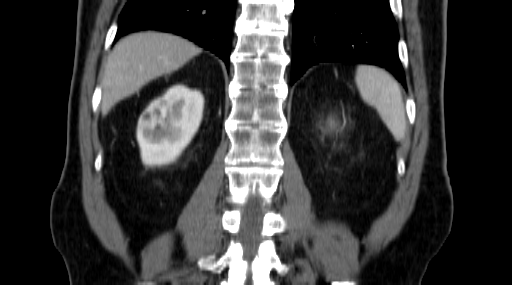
Contrast-enhanced CT, coronal reformat, soft-tissue window (W 400, L 90).
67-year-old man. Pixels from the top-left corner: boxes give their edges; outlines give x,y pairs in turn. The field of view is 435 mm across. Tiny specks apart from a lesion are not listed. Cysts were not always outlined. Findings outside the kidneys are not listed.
The picture shows a tumor in the right kidney, 33 × 23 mm, mean 135 HU; outline (154,100,165,100,169,106,169,122,160,131,151,131,146,128,139,128,137,125,141,112). The picture shows the right kidney, outline (179,82,189,88,198,88,205,101,199,128,192,141,173,163,165,166,145,166,140,159,135,137,136,127,159,132,170,121,168,102,155,97). The left kidney is seen (9 × 6 mm); box (left=328, top=120, right=335, bottom=128).
Tissue diagnosis of the tumor in the right kidney: clear cell RCC.